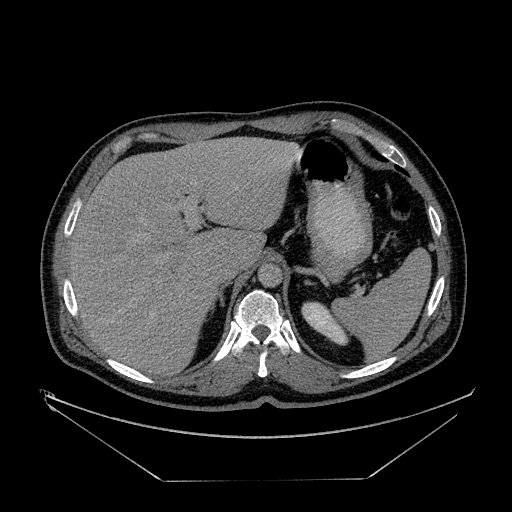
Picture 1: Contrast-enhanced CT, axial slice, soft-tissue window.
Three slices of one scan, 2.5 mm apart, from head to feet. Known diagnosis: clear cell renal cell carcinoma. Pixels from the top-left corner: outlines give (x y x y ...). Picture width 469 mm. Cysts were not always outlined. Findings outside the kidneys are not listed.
Left kidney: outline (306 301 317 301 326 305 337 323 345 330 349 338 349 341 345 345 339 345 317 332 303 318 301 312 302 303).
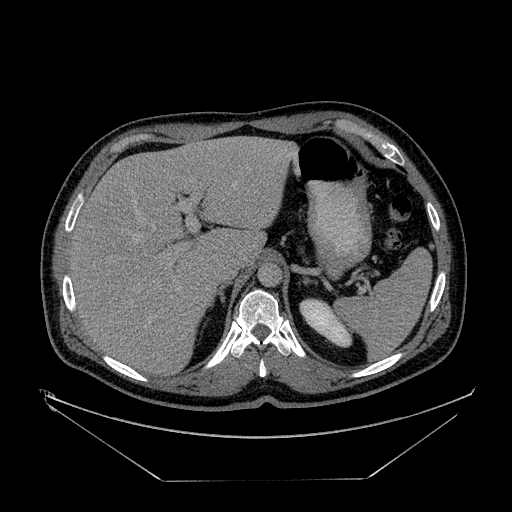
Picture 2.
Left kidney: outline (306 298 315 298 327 302 350 333 352 339 351 345 345 347 336 345 310 327 301 314 299 306 301 301).
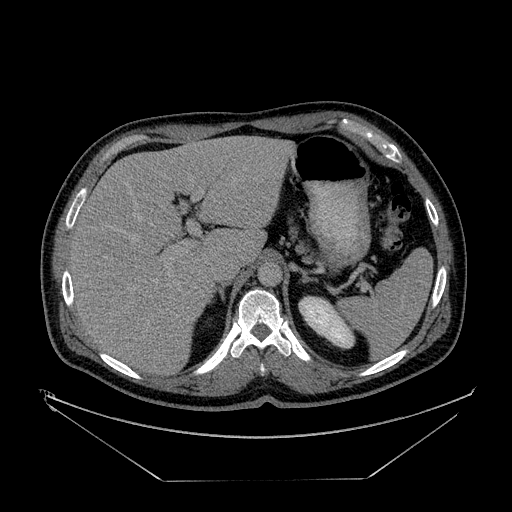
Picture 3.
The left kidney is seen; outline (306 295 322 296 330 301 354 333 354 346 343 349 314 332 305 323 298 309 301 297).